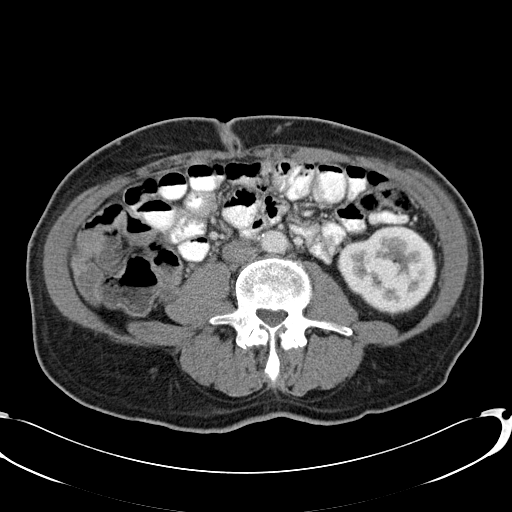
Picture 1: Contrast-enhanced CT (venous phase), axial slice, soft-tissue window (W 350, L 50).
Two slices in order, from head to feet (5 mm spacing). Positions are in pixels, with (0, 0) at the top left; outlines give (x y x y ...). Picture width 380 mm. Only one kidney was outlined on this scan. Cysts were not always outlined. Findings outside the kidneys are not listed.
The left kidney is seen (73 × 64 mm); outline (394 226 408 228 424 239 432 249 436 269 432 285 415 306 407 310 388 312 371 306 354 292 343 276 338 263 341 253 348 245 367 239 381 228).
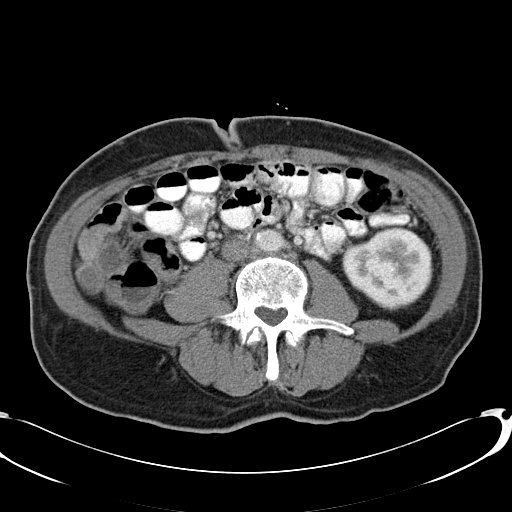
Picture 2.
The picture shows the left kidney, 68 mm in long axis; outline (401 228 414 233 427 247 432 276 418 298 407 305 391 309 379 306 352 285 344 270 343 258 348 249 367 241 377 232).